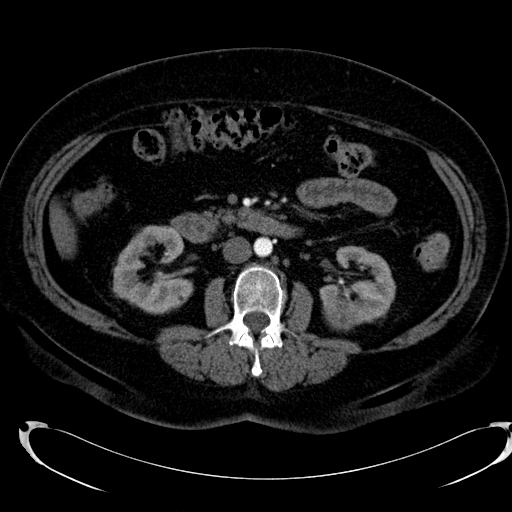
Picture 1: Arterial-phase CT, axial slice, soft-tissue window.
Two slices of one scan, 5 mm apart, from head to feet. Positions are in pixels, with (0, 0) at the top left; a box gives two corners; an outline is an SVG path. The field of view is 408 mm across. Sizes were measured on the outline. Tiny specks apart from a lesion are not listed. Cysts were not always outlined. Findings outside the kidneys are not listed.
The picture shows the right kidney, 71 × 63 mm; outline M149 225L174 229L182 238L183 250L172 262L160 263L164 246L157 243L148 248L151 255L139 257L145 265L136 272L140 280L152 279L156 270L171 273L183 269V278L191 280L193 287L191 295L180 307L161 313L144 311L117 296L113 290V269L120 252L136 232Z. The picture shows a mass in the middle part of the left kidney, 32 mm in long axis; outline M334 300L348 301L358 309L359 323L346 330L333 328L328 325L323 313V307L328 302Z. The picture shows the left kidney (part 1 of 2), 7 mm in long axis; box x1=344 y1=272 x2=352 y2=276. The left kidney (part 2 of 2) is seen; outline M339 248H364L379 255L390 268L395 285L394 297L386 314L372 322L359 324L358 309L348 300L335 299L323 306L319 290L332 282L327 281L329 276L337 279L338 275L333 269L342 272L340 275L346 286L358 280L374 279L369 269L361 270L353 260L349 261L346 268L340 266L336 258Z.
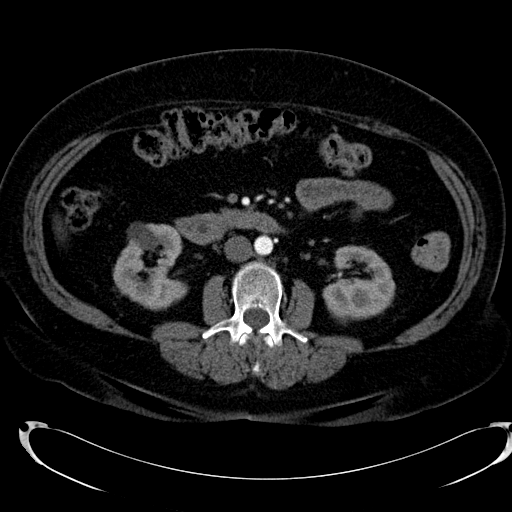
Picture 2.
A right renal cyst is seen (26 × 17 mm); outline M136 222L145 224L156 237L155 246L150 248L139 247L128 239L127 229Z. Right kidney: outline M149 223L166 224L178 232L182 247L169 270L167 277L182 281L187 287L186 293L180 299L158 310L146 308L121 294L113 278V269L120 252L129 240L142 249L155 247L157 237L146 224Z. The edge of the mass in the middle part of the left kidney is seen (17 × 9 mm); outline M331 312L346 313L351 318L343 323L332 315Z. The left kidney is seen (62 × 60 mm); outline M346 246L368 248L375 251L388 265L394 282V292L391 304L384 311L366 318L355 319L346 312L328 310L323 291L328 283L337 279L330 277L337 272L334 258L338 248Z.
The mass in the middle part of the left kidney proved to be clear cell RCC.